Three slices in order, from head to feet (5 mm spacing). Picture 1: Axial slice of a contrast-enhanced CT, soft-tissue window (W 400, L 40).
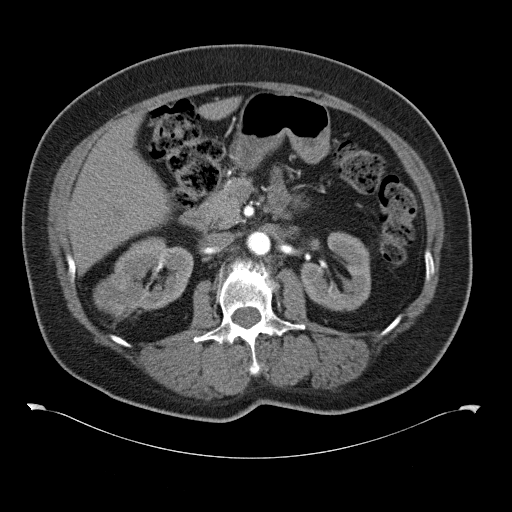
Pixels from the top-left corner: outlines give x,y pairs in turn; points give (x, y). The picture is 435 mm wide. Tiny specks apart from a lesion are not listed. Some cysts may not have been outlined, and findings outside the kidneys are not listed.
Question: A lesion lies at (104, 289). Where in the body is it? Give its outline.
Answer: Mass in the middle part of the right kidney, 36 mm in long axis; outline (111,275,124,276,131,284,133,292,133,300,131,307,118,316,114,316,109,313,98,309,95,304,94,298,95,287,101,280).
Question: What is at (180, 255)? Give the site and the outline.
Answer: Right kidney, 71 mm in long axis; outline (147,237,159,237,165,239,168,247,179,246,191,253,193,262,191,274,179,297,158,308,130,310,134,299,131,284,122,275,111,274,119,257,132,243).
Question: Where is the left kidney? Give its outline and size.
Answer: Outline (338,231,357,238,369,255,370,289,368,296,362,304,351,310,335,310,316,303,307,294,301,279,301,268,311,255,310,261,318,264,321,259,326,261,329,274,325,273,323,277,327,283,332,280,338,289,342,291,342,278,350,280,351,275,343,264,344,260,336,257,335,253,329,249,327,241,330,233), 69 × 60 mm.
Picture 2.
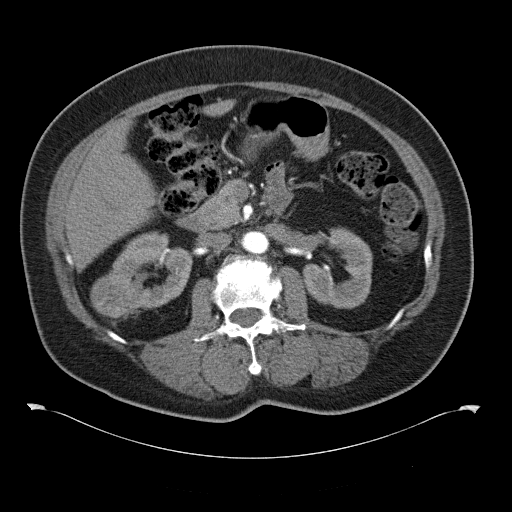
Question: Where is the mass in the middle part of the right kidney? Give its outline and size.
Answer: Outline (111,272,128,276,138,294,136,303,131,311,118,317,110,317,97,312,91,299,91,290,95,281), 41 mm in long axis.
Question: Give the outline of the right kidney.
Answer: Outline (153,231,164,233,168,236,169,247,180,247,191,254,191,269,182,292,168,302,131,311,139,297,137,290,128,276,110,271,112,265,132,238).
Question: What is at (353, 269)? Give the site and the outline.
Answer: Left kidney, 70 × 61 mm; outline (336,228,349,230,360,238,372,255,369,292,364,302,349,308,338,308,318,301,306,290,303,275,306,264,320,266,323,263,329,267,335,283,350,279,344,266,345,260,340,253,329,248,327,242,320,243,321,238,329,235,330,229).
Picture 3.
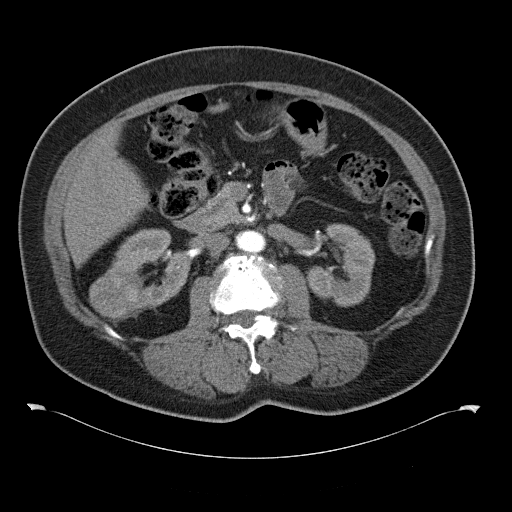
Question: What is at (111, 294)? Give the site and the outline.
Answer: Mass in the middle part of the right kidney, 44 × 42 mm; outline (108,271,128,276,138,287,138,302,128,316,118,319,103,316,90,303,89,290,91,285).
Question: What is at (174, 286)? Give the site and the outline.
Answer: Right kidney; outline (139,230,166,230,169,232,168,247,172,252,184,251,191,260,185,282,175,296,161,304,132,312,139,301,138,286,128,276,107,271,125,238).
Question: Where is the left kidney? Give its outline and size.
Answer: Outline (330,224,343,224,357,230,369,240,374,254,368,292,356,304,343,306,336,304,332,297,318,296,309,287,306,279,307,270,313,266,335,267,332,273,335,277,345,281,348,279,342,267,343,251,332,239,328,238,320,245,320,252,326,253,326,256,315,254,320,235,325,233), 72 mm in long axis.
Pathology of the mass in the middle part of the right kidney: renal cell carcinoma of the clear cell type.